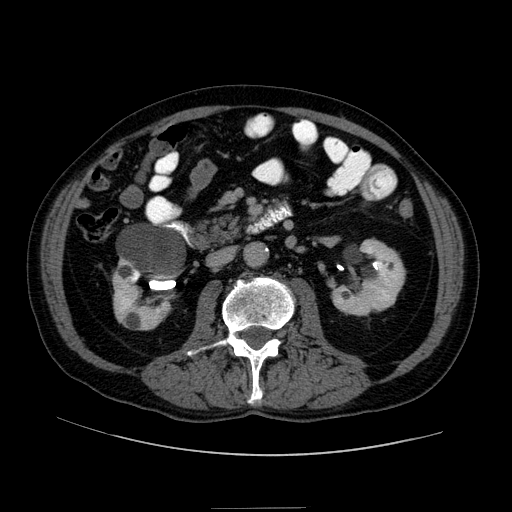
Picture 1: Axial slice of a contrast-enhanced CT, soft-tissue window (W 450, L 110).
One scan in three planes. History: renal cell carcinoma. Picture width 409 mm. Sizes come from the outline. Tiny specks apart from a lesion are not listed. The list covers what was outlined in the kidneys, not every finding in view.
A cyst in the middle part of the right kidney (no. 1) is seen (16 mm in long axis, mean 15 HU). The picture shows the right kidney. A cyst in the middle part of the right kidney (no. 2) is seen (60 mm in long axis, mean 20 HU). The picture shows the left kidney (part 1 of 2), 7 × 6 mm. Left kidney (part 2 of 2): 66 mm in long axis. The picture shows a cyst in the middle part of the left kidney, 15 × 11 mm, mean 15 HU.
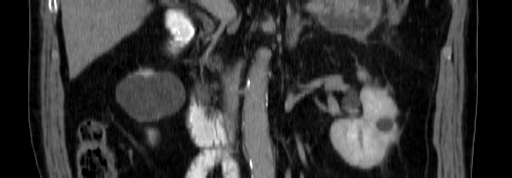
Picture 2: Coronal reformat of a contrast-enhanced CT, soft-tissue window (W 450, L 110).
Right kidney (part 1 of 2): 17 × 4 mm. The picture shows the right kidney (part 2 of 2), 13 × 9 mm, averaging 80 HU. A cyst in the middle part of the right kidney (no. 2) is seen (56 × 40 mm, averaging 15 HU). Left kidney: averaging 160 HU. A cyst in the left kidney is seen (16 × 13 mm, about 20 HU).
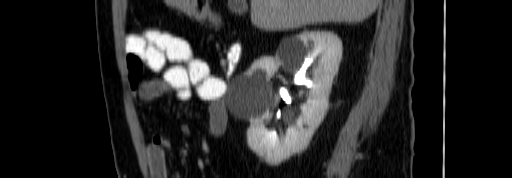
Picture 3: Sagittal reformat of a contrast-enhanced CT, soft-tissue window (W 450, L 110).
The picture shows a cyst in the middle part of the right kidney (no. 2), 45 × 41 mm, averaging 20 HU. Right kidney. A cyst in the upper pole of the right kidney is seen (33 × 24 mm, about 15 HU).
Whole cyst in the middle part of the right kidney (no. 2): 60 × 50 × 42 mm (long axis, short axis, height); volume about 52 mL.